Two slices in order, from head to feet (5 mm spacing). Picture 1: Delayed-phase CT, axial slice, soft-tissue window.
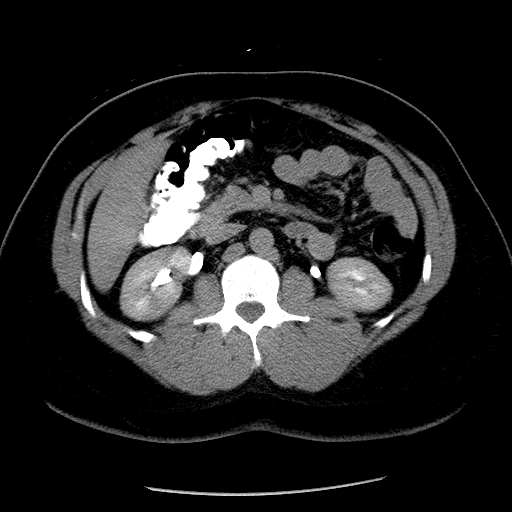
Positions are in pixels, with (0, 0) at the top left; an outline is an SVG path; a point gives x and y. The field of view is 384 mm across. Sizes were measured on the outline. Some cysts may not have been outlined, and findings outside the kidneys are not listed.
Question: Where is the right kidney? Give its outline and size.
Answer: Outline M175 246L186 248L190 253L188 265L191 274L182 284L183 289L177 304L155 320H134L123 315L119 303L120 289L129 267L142 256L155 250Z, 68 × 44 mm.
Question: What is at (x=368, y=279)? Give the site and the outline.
Answer: Left kidney, 54 × 39 mm; outline M342 257H360L371 262L391 284L390 300L370 312H357L342 306L327 289V267Z.
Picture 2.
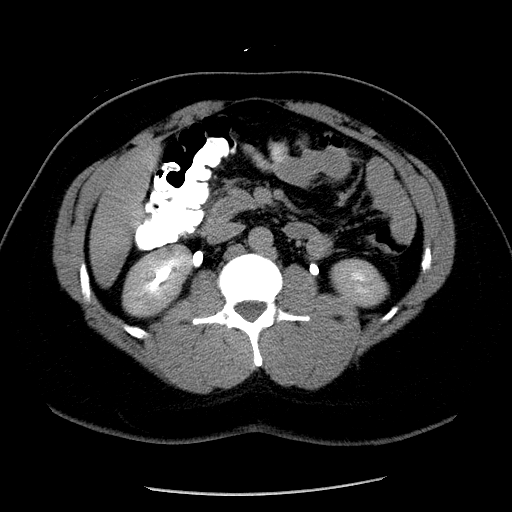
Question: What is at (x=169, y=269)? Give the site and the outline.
Answer: Right kidney, 67 × 42 mm; outline M178 244L186 246L191 254V268L177 299L155 316L144 318L127 314L123 309L121 297L130 267L147 253Z.
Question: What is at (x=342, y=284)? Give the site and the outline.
Answer: Left kidney, 48 × 35 mm; outline M348 258L365 260L384 277L389 292L373 307L352 305L340 298L331 286L329 272L331 266Z.